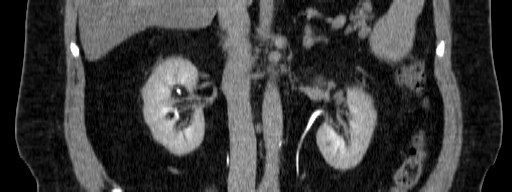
Coronal reformat of a contrast-enhanced CT, soft-tissue window.
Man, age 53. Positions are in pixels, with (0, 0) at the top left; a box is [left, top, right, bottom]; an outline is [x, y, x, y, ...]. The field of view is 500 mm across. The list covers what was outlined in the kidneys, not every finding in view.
Right kidney: 99 × 60 mm; outline [168, 56, 182, 56, 189, 59, 200, 72, 196, 82, 201, 85, 193, 92, 199, 95, 203, 110, 203, 138, 198, 147, 185, 155, 174, 155, 152, 138, 142, 112, 141, 88, 152, 66, 160, 59]. The picture shows the outer part of the left renal mass, 12 × 10 mm; box [314, 77, 324, 86]. The left kidney (part 1 of 2) is seen (6 mm in long axis); box [330, 82, 335, 86]. The left kidney (part 2 of 2) is seen (86 mm in long axis); outline [354, 84, 371, 95, 376, 111, 376, 124, 361, 160, 352, 168, 341, 171, 325, 161, 317, 145, 316, 133, 328, 118, 336, 122, 338, 106, 335, 95, 341, 90, 345, 96, 345, 88].